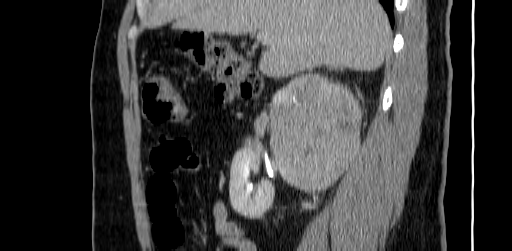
Sagittal reformat of a contrast-enhanced CT (delayed phase), soft-tissue window (W 360, L 60).
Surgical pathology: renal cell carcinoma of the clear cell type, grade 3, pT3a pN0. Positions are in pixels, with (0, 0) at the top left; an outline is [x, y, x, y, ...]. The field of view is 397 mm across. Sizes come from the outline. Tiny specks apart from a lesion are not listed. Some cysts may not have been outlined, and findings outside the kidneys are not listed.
- Right kidney (part 1 of 2): outline [268, 104, 269, 132, 266, 133, 261, 141, 267, 147, 269, 142, 275, 163, 287, 182, 284, 182, 281, 177, 276, 177, 273, 182, 275, 195, 271, 208, 260, 218, 248, 218, 234, 211, 229, 202, 230, 165, 237, 148, 253, 134, 254, 123, 265, 111]
- Right kidney (part 2 of 2): outline [283, 87, 280, 90, 280, 95, 273, 102, 271, 102, 273, 93]
- Region outlined for the tumor in the right kidney: outline [302, 74, 320, 74, 346, 84, 362, 110, 358, 153, 334, 185, 322, 192, 306, 192, 290, 185, 275, 163, 270, 146, 269, 104, 280, 96, 289, 81]